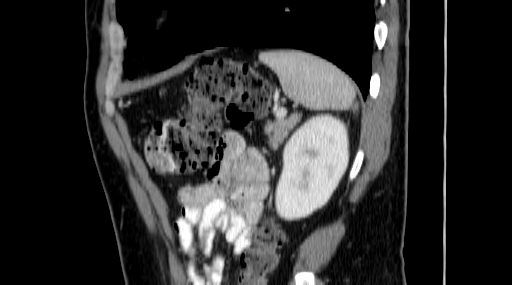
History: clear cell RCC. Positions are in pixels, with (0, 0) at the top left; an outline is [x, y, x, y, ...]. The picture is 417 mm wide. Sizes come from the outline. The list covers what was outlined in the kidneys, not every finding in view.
FINDINGS: Left kidney: 94 mm in long axis, mean 170 HU; outline [328, 113, 341, 120, 346, 129, 346, 168, 322, 207, 306, 217, 287, 220, 280, 216, 275, 203, 286, 142, 311, 117].
Contrast-enhanced CT, sagittal reformat, soft-tissue window (W 360, L 60).